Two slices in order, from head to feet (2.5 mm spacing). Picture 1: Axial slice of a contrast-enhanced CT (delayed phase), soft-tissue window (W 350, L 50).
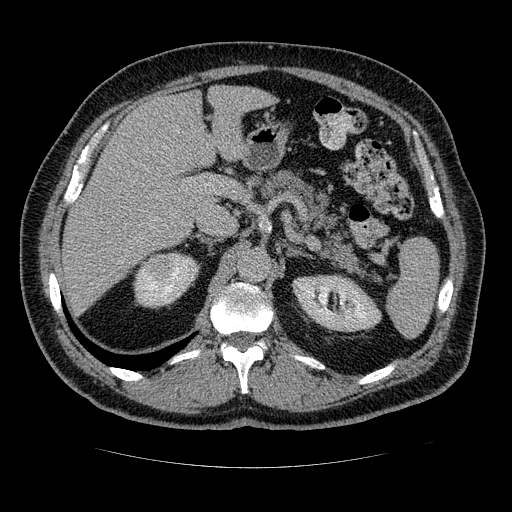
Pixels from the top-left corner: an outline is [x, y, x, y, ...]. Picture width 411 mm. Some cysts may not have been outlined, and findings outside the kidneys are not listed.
- Mass in the upper pole of the right kidney: 2.6 × 2.4 cm, averaging 90 HU; outline [157, 253, 164, 253, 168, 254, 173, 259, 174, 264, 174, 270, 171, 277, 164, 282, 159, 282, 150, 278, 143, 266, 150, 256]
- Right kidney: about 120 HU; outline [169, 252, 189, 255, 199, 264, 198, 274, 192, 285, 174, 303, 156, 308, 136, 305, 133, 282, 136, 271, 144, 263, 142, 266, 148, 277, 160, 283, 169, 280, 175, 270, 173, 260, 167, 253]
- Left kidney: 7.8 × 4.5 cm, about 105 HU; outline [335, 274, 350, 278, 374, 301, 381, 318, 373, 328, 344, 332, 327, 329, 309, 319, 292, 291, 292, 280, 305, 276]
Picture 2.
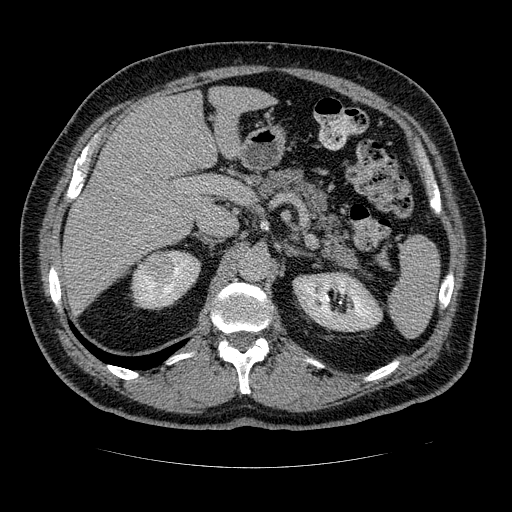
- Mass in the upper pole of the right kidney: 2.8 × 2.7 cm, mean 90 HU; outline [157, 251, 167, 251, 172, 256, 176, 266, 174, 276, 170, 282, 164, 284, 158, 284, 150, 280, 144, 275, 142, 268, 142, 264, 146, 257, 152, 252]
- Right kidney: about 120 HU; outline [168, 250, 190, 253, 200, 262, 200, 271, 194, 284, 173, 305, 157, 309, 135, 305, 131, 284, 138, 264, 142, 262, 144, 274, 149, 280, 163, 285, 172, 280, 176, 272, 176, 263]
- Left kidney: 7.9 × 4.8 cm, mean 105 HU; outline [348, 273, 358, 278, 381, 308, 382, 318, 373, 328, 344, 332, 327, 329, 311, 320, 299, 305, 293, 292, 292, 280, 300, 275]
The mass in the upper pole of the right kidney proved to be renal cell carcinoma of the clear cell type.